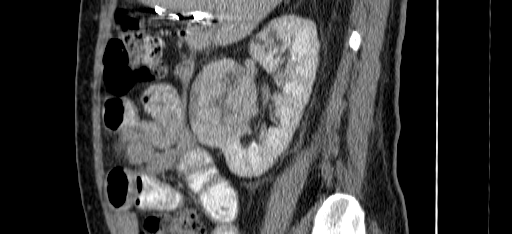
Contrast-enhanced CT, sagittal reformat, soft-tissue window (W 360, L 60).
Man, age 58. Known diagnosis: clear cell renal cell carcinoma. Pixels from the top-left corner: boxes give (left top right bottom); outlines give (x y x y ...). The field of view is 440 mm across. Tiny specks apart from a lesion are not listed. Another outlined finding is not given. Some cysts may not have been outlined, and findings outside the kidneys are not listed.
- Right renal mass: 79 × 61 mm; outline (229 58 240 63 255 82 258 111 235 140 219 147 205 146 198 142 190 125 191 86 204 65 216 59)
- Right renal cyst: 11 × 6 mm; box (252 37 263 44)
- Right kidney: outline (283 14 307 17 316 24 320 45 318 66 309 100 288 147 275 159 271 168 258 177 239 177 231 172 219 148 235 140 250 122 252 129 257 123 262 105 258 89 265 82 268 84 271 92 277 89 270 75 261 66 256 65 257 73 254 79 242 65 250 56 249 44 251 40 255 45 263 44 263 40 255 35 271 19)